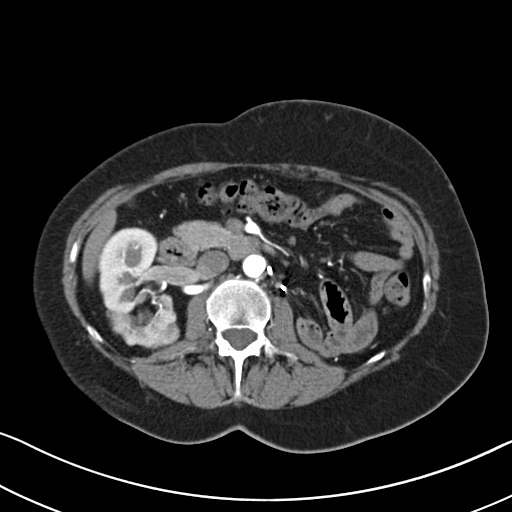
Picture 1: Axial slice of a contrast-enhanced CT (arterial phase), soft-tissue window (W 400, L 40).
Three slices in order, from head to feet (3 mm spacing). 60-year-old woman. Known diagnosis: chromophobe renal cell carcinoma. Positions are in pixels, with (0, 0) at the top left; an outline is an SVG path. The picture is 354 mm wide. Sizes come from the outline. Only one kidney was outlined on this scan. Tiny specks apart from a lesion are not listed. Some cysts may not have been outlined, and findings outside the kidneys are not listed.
The right kidney is seen (87 × 50 mm); outline M141 228L153 233L156 239L158 260H154L153 264H162L167 268L169 283L164 292L173 300L177 327L171 325L164 332L169 340L177 338L173 342L154 348L131 345L113 330L127 334L132 329V321L122 311L115 310L107 315L99 287V260L106 240L120 229Z.
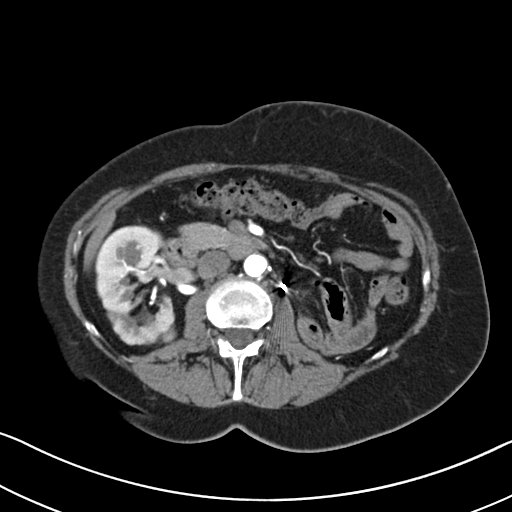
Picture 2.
The right kidney is seen (86 × 52 mm); outline M143 226L162 235L163 241L158 253L169 270L168 280L164 287L159 286L157 294L169 296L173 305L174 329L167 332L169 341L158 340L149 344H128L113 330L96 292L94 268L96 256L107 235L121 227Z.
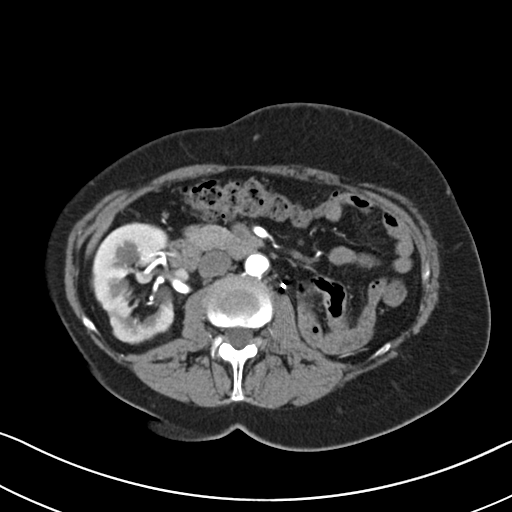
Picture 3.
The right kidney is seen (85 mm in long axis); outline M132 222L153 224L167 234L164 250L167 278L163 285L167 289L159 291L157 296L162 303L171 299L174 311L173 322L167 331L138 343L124 342L114 335L109 318L96 299L91 283L96 249L112 230Z. The picture shows the edge of the mass in the right kidney, 10 mm in long axis; outline M163 290H169L171 297L166 302L159 301L157 296L159 291Z.